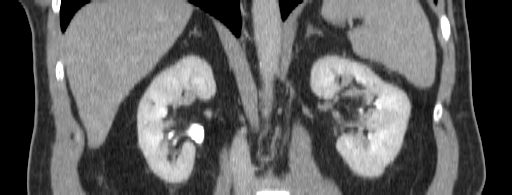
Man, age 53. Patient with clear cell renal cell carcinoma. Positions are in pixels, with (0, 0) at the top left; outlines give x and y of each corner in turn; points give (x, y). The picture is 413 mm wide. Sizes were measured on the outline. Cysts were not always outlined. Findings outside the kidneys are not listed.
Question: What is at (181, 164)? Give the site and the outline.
Answer: Right kidney, 108 × 54 mm; <outline>192 53 209 64 216 91 206 101 196 98 190 104 180 106 174 112 173 119 176 122 172 129 183 130 191 122 197 124 198 140 191 175 185 181 174 185 155 175 139 148 137 111 141 96 153 77 164 68</outline>.
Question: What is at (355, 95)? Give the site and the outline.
Answer: Edge of the tumor in the left kidney, 17 × 9 mm; <outline>350 87 357 87 362 93 359 98 353 98 349 95 343 95 342 93 345 90 349 88</outline>.
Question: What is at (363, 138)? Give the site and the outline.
Answer: Left kidney; <outline>329 53 364 62 378 76 400 87 409 99 410 115 403 144 394 159 377 178 366 179 352 172 336 148 339 124 337 132 337 121 330 112 325 110 324 99 315 95 311 89 310 75 313 63</outline>.
Contrast-enhanced CT, coronal reformat, soft-tissue window (W 400, L 40).